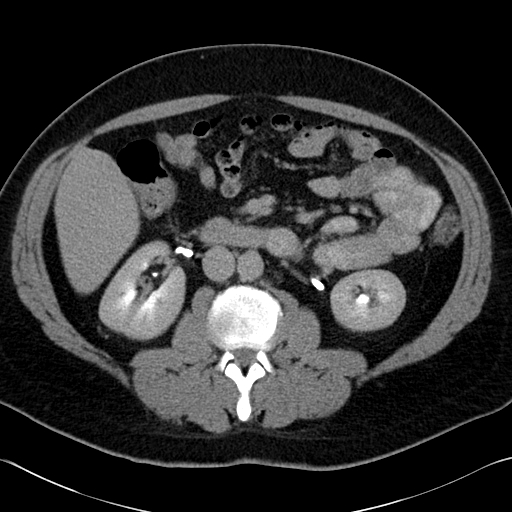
Delayed-phase CT, axial slice, soft-tissue window.
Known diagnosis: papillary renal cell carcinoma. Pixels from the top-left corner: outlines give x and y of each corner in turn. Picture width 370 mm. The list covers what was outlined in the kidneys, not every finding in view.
The picture shows the right kidney, 7.4 × 5.5 cm; <outline>163 241 168 245 185 275 185 294 179 313 163 333 152 338 133 338 110 329 99 316 100 302 107 286 136 249 149 242</outline>. The left kidney is seen (5.5 × 4.5 cm); <outline>366 269 379 269 392 273 400 279 405 291 405 304 393 323 373 330 354 331 336 322 331 308 330 294 338 279</outline>.